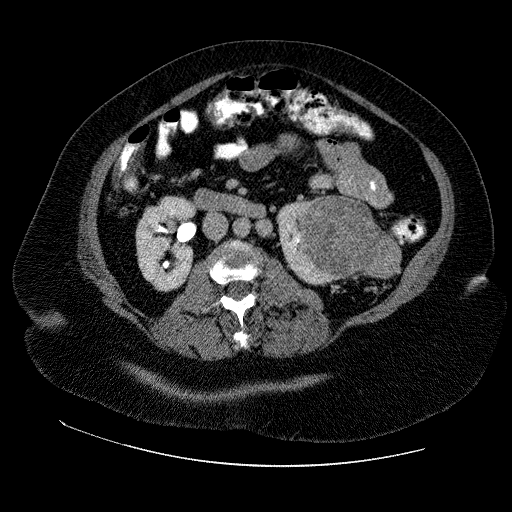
Picture 1: Delayed-phase CT, axial slice, soft-tissue window.
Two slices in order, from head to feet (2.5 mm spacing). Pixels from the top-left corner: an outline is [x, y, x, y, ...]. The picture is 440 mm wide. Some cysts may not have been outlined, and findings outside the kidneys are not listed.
Right kidney: 84 mm in long axis; outline [165, 196, 182, 197, 195, 209, 190, 219, 191, 238, 188, 243, 193, 252, 192, 262, 183, 284, 169, 291, 158, 291, 143, 276, 139, 267, 135, 231, 148, 206, 157, 204]. The picture shows the left kidney, outline [308, 201, 296, 218, 298, 250, 315, 270, 338, 279, 322, 285, 308, 284, 288, 267, 279, 242, 278, 211, 286, 204]. A tumor in the left kidney is seen (101 × 70 mm); outline [318, 196, 344, 196, 366, 204, 374, 222, 401, 249, 400, 270, 386, 278, 355, 272, 348, 277, 334, 278, 318, 272, 298, 250, 299, 240, 296, 231, 299, 212, 309, 201].
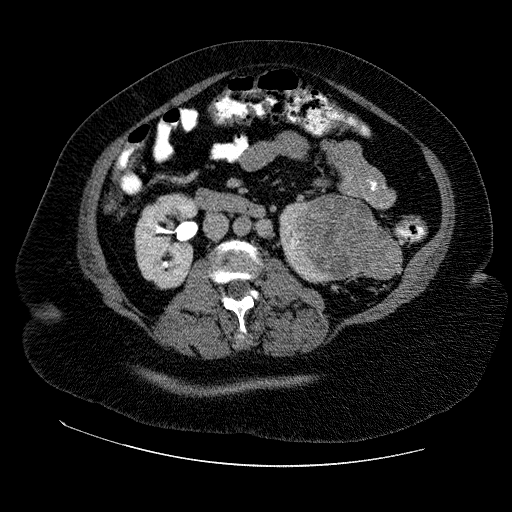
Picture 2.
Right kidney: 84 × 53 mm; outline [182, 194, 191, 198, 196, 208, 189, 241, 193, 250, 192, 258, 181, 284, 160, 288, 141, 274, 135, 255, 134, 231, 145, 206, 160, 196]. The picture shows the left kidney, outline [307, 202, 295, 218, 293, 235, 296, 248, 314, 271, 332, 280, 316, 283, 308, 281, 286, 262, 280, 242, 279, 217, 286, 205]. A tumor in the left kidney is seen (101 mm in long axis); outline [327, 194, 362, 201, 379, 225, 388, 230, 400, 246, 402, 257, 401, 269, 386, 279, 361, 274, 333, 280, 325, 277, 312, 269, 297, 248, 294, 231, 299, 211, 306, 203].
Pathology of the tumor in the left kidney: renal cell carcinoma of the clear cell type.